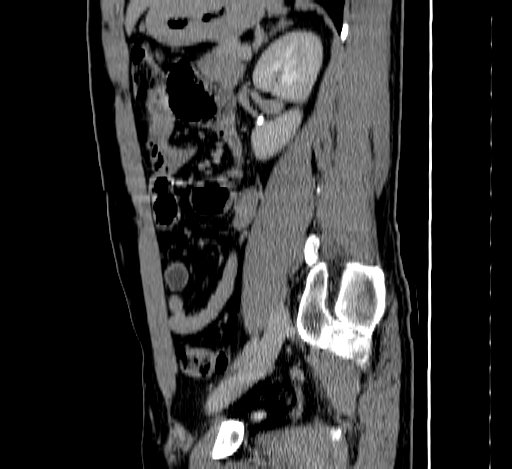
Sagittal reformat of a contrast-enhanced CT (delayed phase), soft-tissue window (W 300, L 70).
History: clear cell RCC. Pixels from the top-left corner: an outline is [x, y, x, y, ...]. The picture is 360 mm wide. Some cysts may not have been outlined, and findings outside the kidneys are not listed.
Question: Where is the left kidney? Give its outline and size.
Answer: Outline [303, 28, 315, 32, 320, 38, 322, 63, 303, 104, 303, 115, 297, 130, 281, 151, 262, 162, 255, 158, 253, 152, 252, 131, 270, 119, 276, 107, 269, 93, 260, 91, 253, 84, 253, 71, 263, 50, 274, 39, 286, 32], 9.9 × 4.4 cm, about 105 HU.